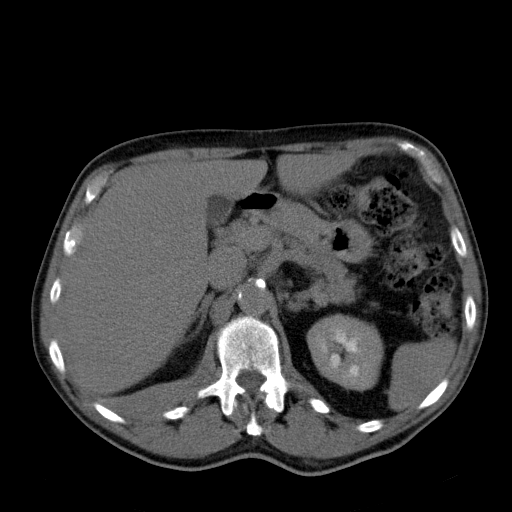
Picture 1: Axial slice of a contrast-enhanced CT (delayed phase), soft-tissue window.
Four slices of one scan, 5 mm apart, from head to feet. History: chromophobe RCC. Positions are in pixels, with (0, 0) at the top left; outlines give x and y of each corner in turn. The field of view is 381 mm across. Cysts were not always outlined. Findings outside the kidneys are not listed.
The picture shows the left kidney, 65 × 54 mm; <outline>342 313 357 317 375 327 383 344 383 357 378 379 372 388 362 391 346 389 318 372 306 341 307 331 318 319</outline>.
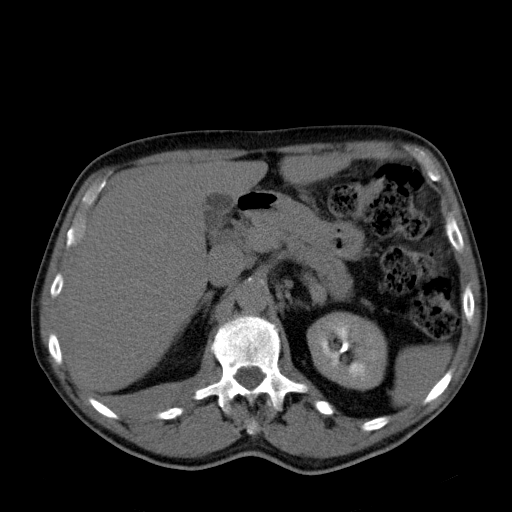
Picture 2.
The left kidney is seen (68 × 54 mm); <outline>341 310 366 317 377 324 387 344 387 363 379 385 364 390 347 388 316 370 306 339 307 329 315 319</outline>.
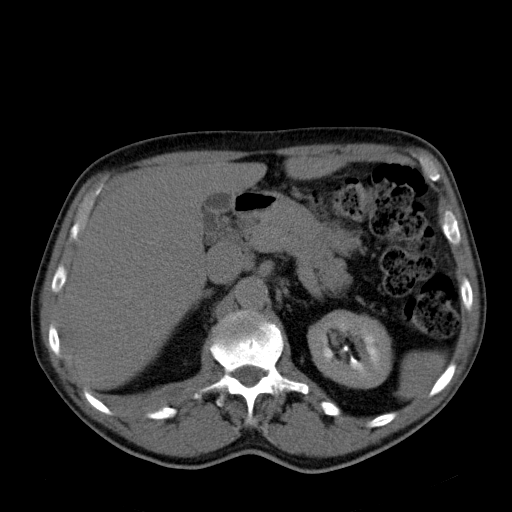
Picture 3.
Left kidney: 70 × 56 mm; <outline>335 309 364 313 377 319 391 341 393 357 388 375 377 386 366 389 347 387 324 376 311 358 306 337 308 327</outline>.
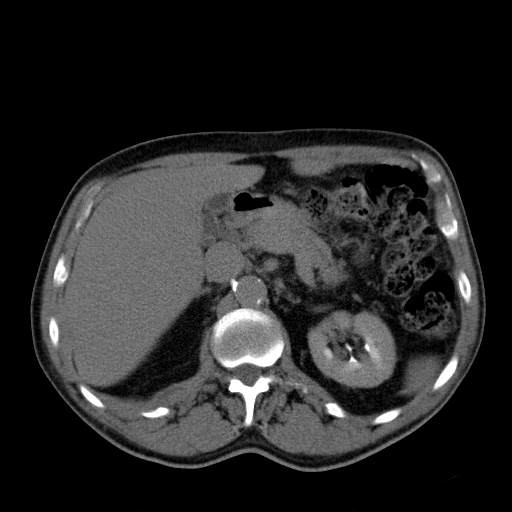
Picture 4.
The left kidney is seen (70 × 59 mm); <outline>336 310 345 310 354 314 366 310 377 314 394 340 396 360 391 375 376 386 354 388 326 376 312 360 307 341 309 329</outline>.